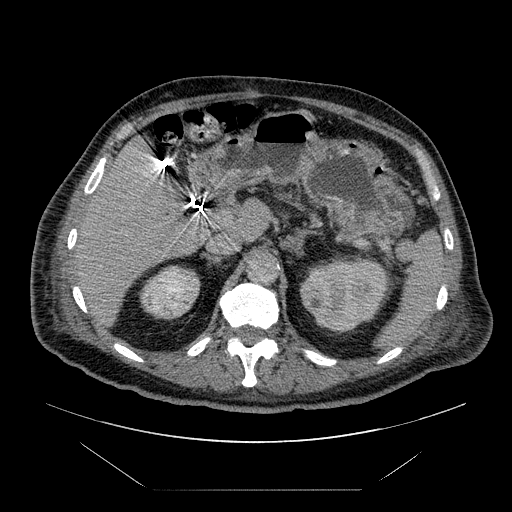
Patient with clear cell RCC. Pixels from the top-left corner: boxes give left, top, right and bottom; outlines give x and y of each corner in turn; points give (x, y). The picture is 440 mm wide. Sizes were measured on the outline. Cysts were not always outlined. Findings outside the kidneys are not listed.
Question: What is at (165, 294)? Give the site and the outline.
Answer: Right kidney, 56 mm in long axis; <outline>169 265 177 265 195 271 200 281 199 292 188 311 179 317 167 319 155 318 143 311 139 293 148 278</outline>.
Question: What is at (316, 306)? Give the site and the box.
Answer: Left renal cyst, 9 × 8 mm; <box>311 299 320 307</box>.
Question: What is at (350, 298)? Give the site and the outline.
Answer: Left kidney, 79 mm in long axis; <outline>368 258 387 270 387 295 373 318 352 330 335 332 321 327 302 303 300 284 308 269 316 265</outline>.
Axial slice of a contrast-enhanced CT, soft-tissue window.